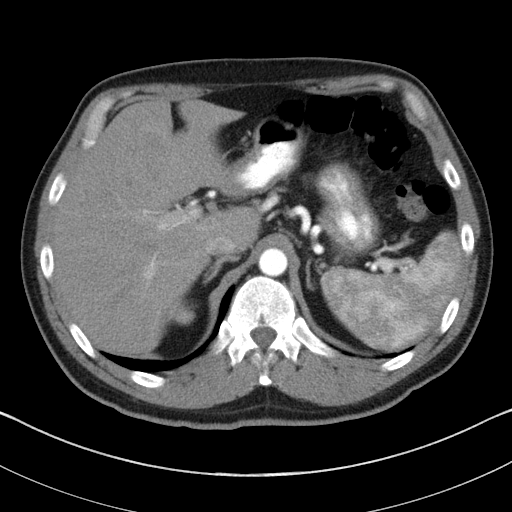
Picture 1: Axial slice of an arterial-phase CT, soft-tissue window (W 400, L 50).
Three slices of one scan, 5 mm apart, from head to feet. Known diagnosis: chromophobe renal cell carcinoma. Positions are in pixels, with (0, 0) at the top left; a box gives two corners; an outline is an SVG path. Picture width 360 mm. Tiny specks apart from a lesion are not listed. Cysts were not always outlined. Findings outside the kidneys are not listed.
FINDINGS: Right kidney: 18 × 16 mm, mean 55 HU; outline M180 303L192 306L194 317L188 324L177 323L171 319V310Z.
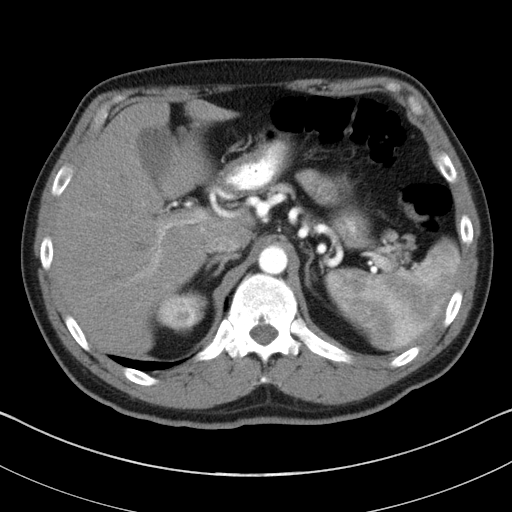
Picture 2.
FINDINGS:
1. Right kidney: 37 × 28 mm, about 110 HU; outline M186 292H194L202 295L199 296L197 302L199 309L203 310V317L191 329L188 326L180 328L179 331H176L161 325L157 320L159 305L170 296Z.
2. The edge of the right renal cyst (no. 1) is seen (7 mm in long axis); box x1=180 y1=327 x2=189 y2=332.
3. The picture shows the outer part of the right renal cyst (no. 2), 10 mm in long axis; outline M199 296H203L206 301L203 309L199 308Z.
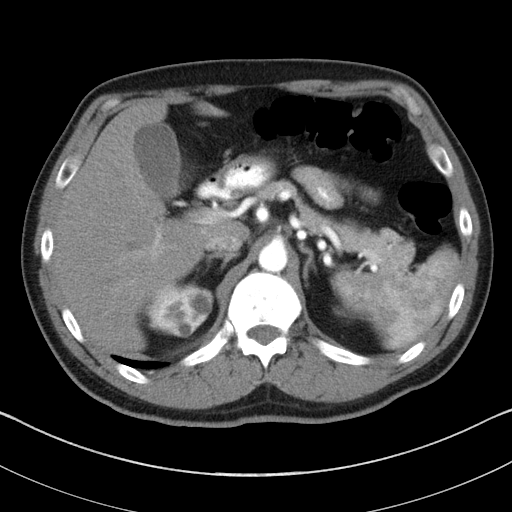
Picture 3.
FINDINGS:
1. Right renal cyst (no. 3): 10 × 7 mm; box x1=139 y1=311 x2=149 y2=323.
2. The right kidney is seen (50 × 38 mm, mean 115 HU); outline M193 284L211 291V308L206 296L201 292L190 300L191 307L198 314H207L210 310L206 320L192 333L191 325L185 321L178 326L180 336L151 329L149 326L146 307L159 289Z.
3. A right renal cyst (no. 1) is seen (11 mm in long axis, about 10 HU); outline M185 322L190 324L191 332L188 336L180 335L178 330L179 323Z.
4. A right renal cyst (no. 2) is seen (16 × 13 mm, about 20 HU); outline M201 293L206 296L210 305V309L207 313H198L191 307V300L195 294Z.